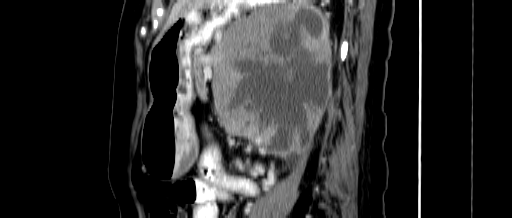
Contrast-enhanced CT, sagittal reformat, soft-tissue window (W 300, L 70).
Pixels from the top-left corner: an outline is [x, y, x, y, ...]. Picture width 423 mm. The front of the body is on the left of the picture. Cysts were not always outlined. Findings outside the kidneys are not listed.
Region outlined for the tumor in the left kidney: outline [308, 3, 317, 6, 328, 19, 331, 52, 330, 93, 308, 150, 303, 152, 297, 159, 284, 159, 264, 153, 258, 146, 246, 139, 230, 135, 220, 125, 213, 111, 214, 70, 206, 55, 214, 43, 221, 38, 223, 30, 231, 22, 245, 17, 254, 9, 262, 6].
The tumor in the left kidney proved to be renal cell carcinoma of the clear cell type.